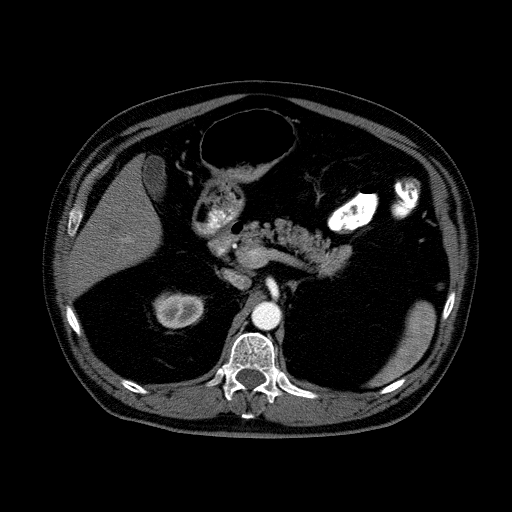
Picture 1: Contrast-enhanced CT, axial slice, soft-tissue window (W 400, L 90).
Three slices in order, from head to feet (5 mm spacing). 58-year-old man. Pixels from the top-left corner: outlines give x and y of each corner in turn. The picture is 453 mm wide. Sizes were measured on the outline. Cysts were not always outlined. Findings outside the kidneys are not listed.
FINDINGS: The picture shows the right kidney, 4.5 cm in long axis, mean 100 HU; <outline>162 293 180 293 202 298 203 309 197 321 182 327 170 328 159 323 153 302</outline>.
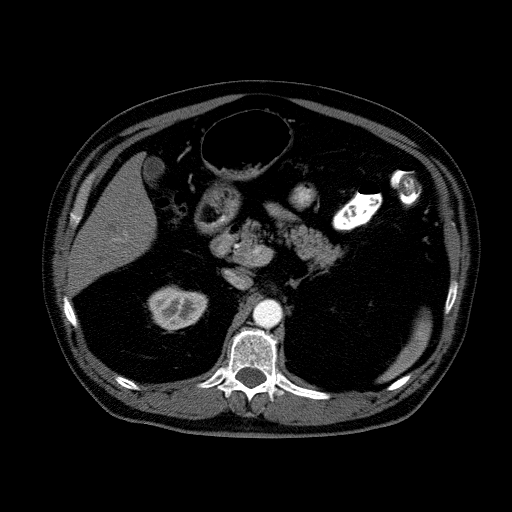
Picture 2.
FINDINGS: The picture shows the right kidney, 5.4 cm in long axis, about 110 HU; <outline>171 285 206 295 207 306 193 324 175 330 164 329 155 324 148 308 148 298 153 292</outline>.
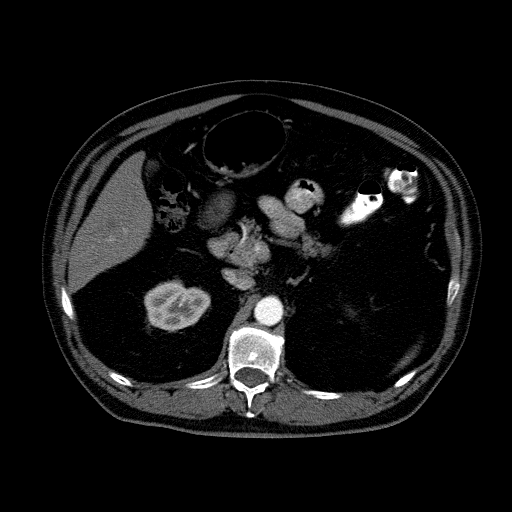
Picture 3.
FINDINGS: Right kidney: 5.9 cm in long axis, averaging 110 HU; <outline>177 280 186 287 196 287 208 293 209 305 193 324 177 330 166 330 148 321 144 297 147 291 161 283</outline>.